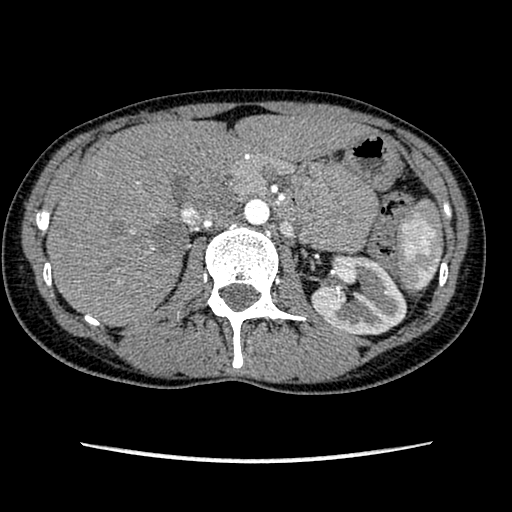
Picture 1: Axial slice of an arterial-phase CT, soft-tissue window (W 350, L 50).
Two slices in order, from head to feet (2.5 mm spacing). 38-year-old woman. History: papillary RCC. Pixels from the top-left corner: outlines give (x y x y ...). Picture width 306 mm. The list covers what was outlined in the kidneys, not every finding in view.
Left kidney: 57 × 46 mm; outline (363 257 377 263 392 278 403 296 405 312 399 323 382 333 354 334 327 323 312 305 311 296 318 288 320 280 329 274 332 258).
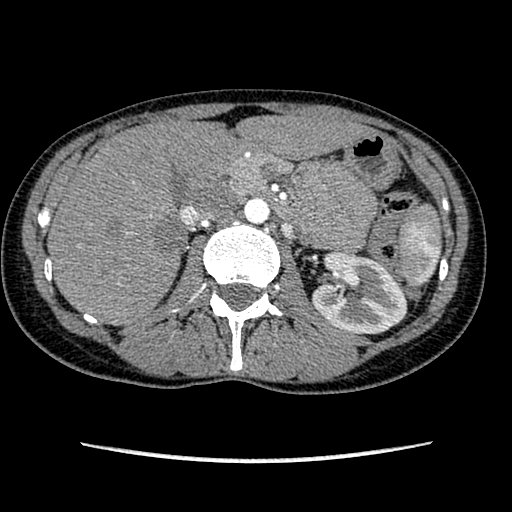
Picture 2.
The left kidney is seen (60 × 46 mm); outline (335 252 369 258 383 266 404 296 405 313 403 319 378 333 354 333 329 323 312 302 312 294 319 285 320 278 328 271 324 264 325 255).